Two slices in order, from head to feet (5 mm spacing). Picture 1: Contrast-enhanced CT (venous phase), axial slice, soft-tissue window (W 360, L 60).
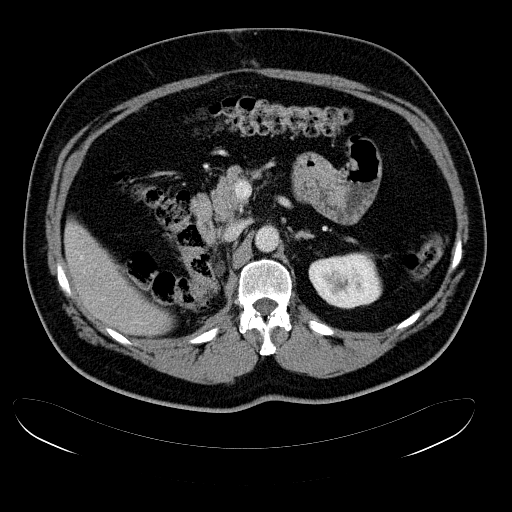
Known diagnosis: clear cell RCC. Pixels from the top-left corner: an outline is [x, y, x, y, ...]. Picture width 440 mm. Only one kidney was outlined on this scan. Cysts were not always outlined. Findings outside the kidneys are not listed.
Left kidney: 66 mm in long axis, about 155 HU; outline [354, 252, 369, 254, 380, 278, 381, 291, 378, 298, 366, 305, 343, 308, 329, 304, 319, 296, 308, 273, 313, 261].
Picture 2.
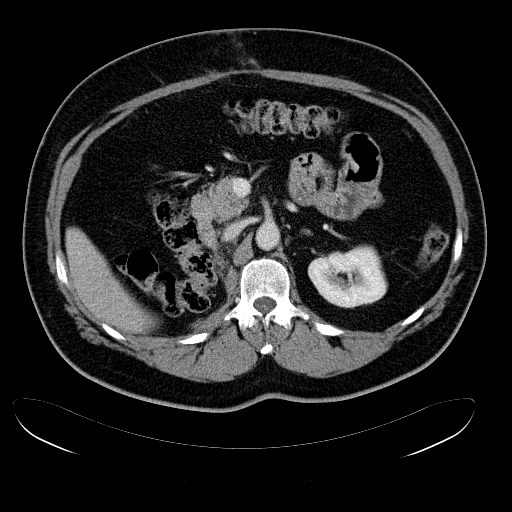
The picture shows the left kidney, 71 mm in long axis; outline [359, 245, 373, 246, 380, 257, 387, 282, 387, 289, 380, 299, 367, 304, 344, 307, 334, 305, 319, 294, 307, 272, 312, 260, 334, 251, 346, 252].